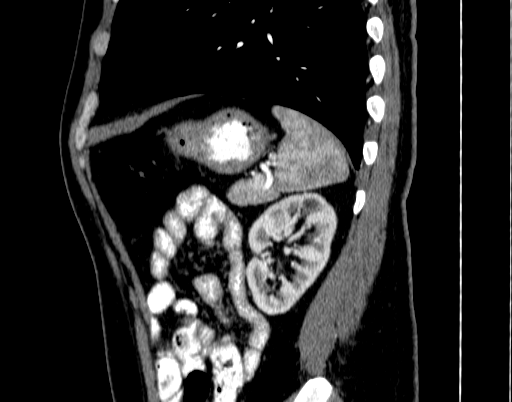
Sagittal reformat of a contrast-enhanced CT (arterial phase), soft-tissue window (W 300, L 70).
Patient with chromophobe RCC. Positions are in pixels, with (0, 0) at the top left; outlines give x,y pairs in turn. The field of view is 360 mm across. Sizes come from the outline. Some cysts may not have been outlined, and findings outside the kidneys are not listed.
The left kidney is seen; outline (316,193,329,203,336,217,336,228,329,256,313,283,290,309,284,313,264,313,256,304,247,281,246,268,254,255,248,242,248,233,258,216,273,203,291,195).